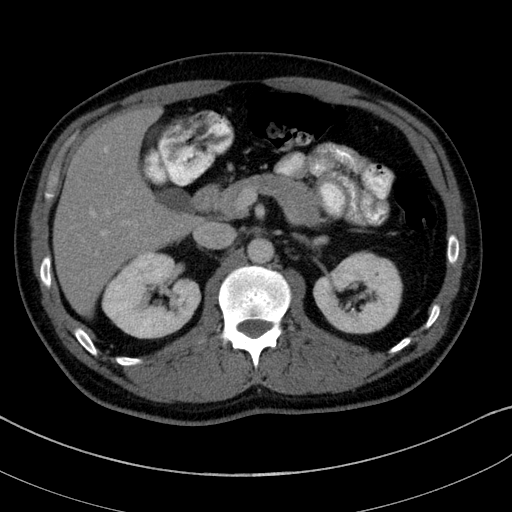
Axial slice of a venous-phase CT, soft-tissue window, mean of 3 thin slices.
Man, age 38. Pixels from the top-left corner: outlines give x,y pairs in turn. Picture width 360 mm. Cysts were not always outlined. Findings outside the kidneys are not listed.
| Finding | Details | Position |
|---|---|---|
| Right kidney | 7.1 × 6.1 cm | outline (147,253,170,256,180,276,193,280,201,294,201,300,191,319,177,331,159,338,139,338,125,333,104,313,101,306,104,290,111,279,133,258) |
| Left kidney | 6.2 × 5.7 cm | outline (356,253,369,253,389,260,398,272,401,293,396,313,381,329,368,333,350,333,337,329,325,319,314,297,314,287,319,277) |